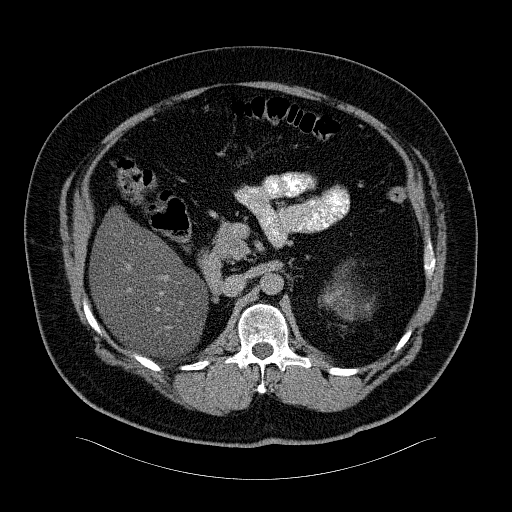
Picture 1: Contrast-enhanced CT, axial slice, soft-tissue window.
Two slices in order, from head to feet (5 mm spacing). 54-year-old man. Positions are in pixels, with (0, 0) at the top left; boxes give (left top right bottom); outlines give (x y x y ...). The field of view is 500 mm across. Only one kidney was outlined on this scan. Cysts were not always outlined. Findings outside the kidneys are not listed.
The picture shows the left kidney (part 1 of 2), box (340 269 345 276). The picture shows the left kidney (part 2 of 2), outline (338 277 341 282 347 284 356 303 359 304 371 302 372 306 368 314 365 311 360 312 357 308 358 311 355 313 354 318 350 320 342 318 335 309 323 305 322 302 319 298 327 287 332 286).
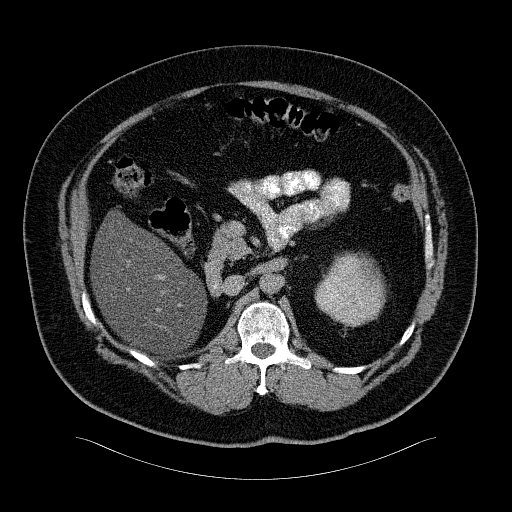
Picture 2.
The picture shows the left kidney, 75 × 71 mm; outline (346 251 362 253 375 260 386 290 385 302 378 316 357 326 346 326 332 319 317 307 314 298 314 290 334 257).